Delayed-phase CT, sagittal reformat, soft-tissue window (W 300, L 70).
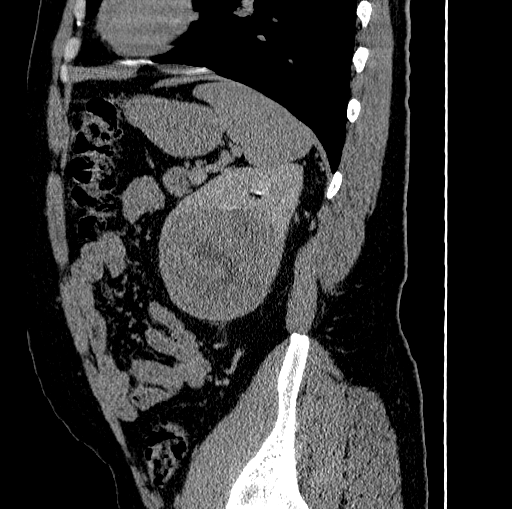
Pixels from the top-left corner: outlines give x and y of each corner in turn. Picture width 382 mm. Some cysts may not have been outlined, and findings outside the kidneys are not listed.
[{"finding": "left renal mass", "details": "101 mm in long axis, averaging 55 HU", "outline": "<outline>211 202 233 205 252 202 260 204 270 210 286 231 279 267 263 301 243 315 225 321 217 321 216 324 207 319 199 319 179 308 170 298 159 266 160 236 168 215 183 203</outline>"}, {"finding": "left kidney", "details": "about 85 HU", "outline": "<outline>282 163 296 163 303 167 303 186 299 202 286 229 281 226 270 210 253 201 233 204 184 202 177 207 184 198 230 167 271 167</outline>"}]
The left renal mass proved to be renal cell carcinoma of the clear cell type.